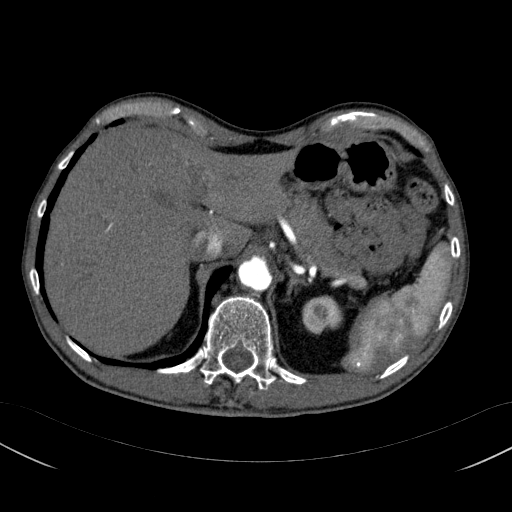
TECHNIQUE: Axial slice of a contrast-enhanced CT (arterial phase), soft-tissue window (W 450, L 110), mean of 3 thin slices.
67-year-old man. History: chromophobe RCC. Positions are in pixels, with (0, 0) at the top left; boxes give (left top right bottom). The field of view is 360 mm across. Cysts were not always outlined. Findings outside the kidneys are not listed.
FINDINGS: The picture shows the left kidney, 30 mm in long axis; box (302 295 343 334).